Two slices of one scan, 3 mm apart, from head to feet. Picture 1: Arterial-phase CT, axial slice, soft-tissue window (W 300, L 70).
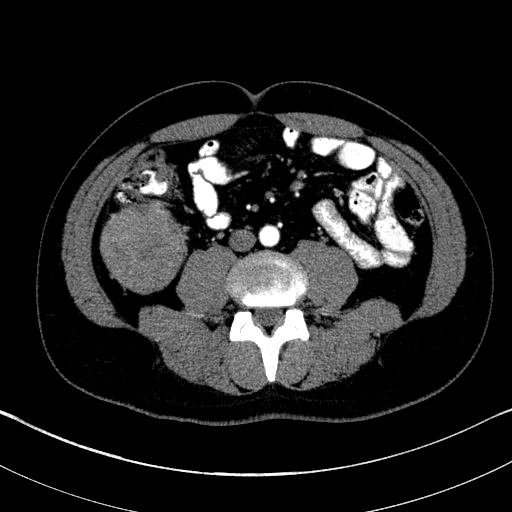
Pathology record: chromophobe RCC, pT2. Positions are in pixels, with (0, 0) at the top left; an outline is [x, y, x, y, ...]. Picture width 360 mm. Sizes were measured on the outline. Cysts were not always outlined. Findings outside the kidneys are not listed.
[{"finding": "tumor in the right kidney", "details": "6.7 × 6.2 cm", "outline": "[157, 200, 164, 204, 175, 222, 185, 228, 187, 252, 167, 285, 141, 293, 125, 288, 111, 276, 100, 252, 103, 227, 112, 213, 130, 205]"}]
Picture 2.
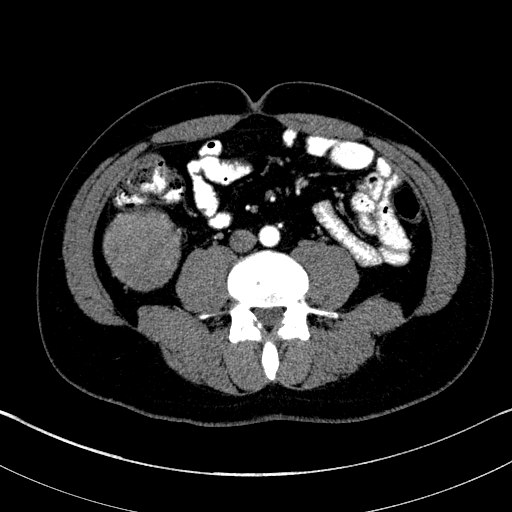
[{"finding": "tumor in the right kidney", "details": "6.0 × 5.5 cm", "outline": "[154, 209, 166, 214, 174, 228, 179, 231, 179, 257, 171, 277, 161, 286, 147, 290, 135, 289, 113, 275, 104, 256, 103, 240, 107, 228, 118, 213]"}]